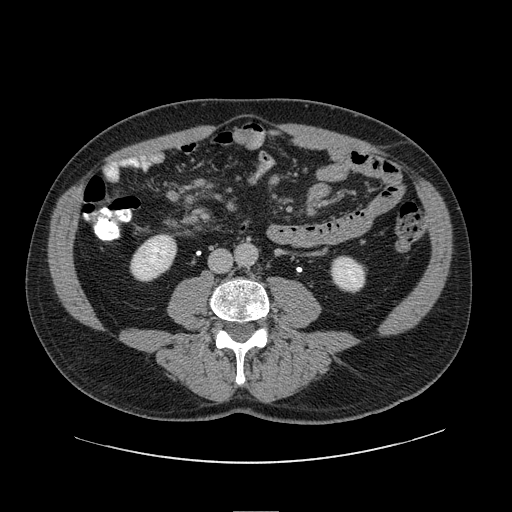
Picture 1: Axial slice of a delayed-phase CT, soft-tissue window.
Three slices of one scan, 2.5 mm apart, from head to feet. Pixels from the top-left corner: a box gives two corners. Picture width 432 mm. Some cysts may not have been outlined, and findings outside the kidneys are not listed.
| Finding | Details | Position |
|---|---|---|
| Right kidney | 4.7 cm in long axis | box x1=130 y1=234 x2=177 y2=282 |
| Left kidney | 3.5 × 2.9 cm | box x1=330 y1=255 x2=365 y2=292 |
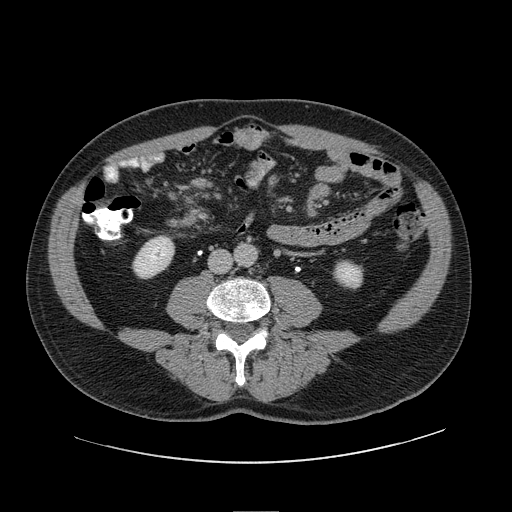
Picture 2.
| Finding | Details | Position |
|---|---|---|
| Right kidney | 4.3 × 2.8 cm | box x1=132 y1=236 x2=174 y2=278 |
| Left kidney | 2.9 × 2.3 cm | box x1=332 y1=260 x2=363 y2=289 |
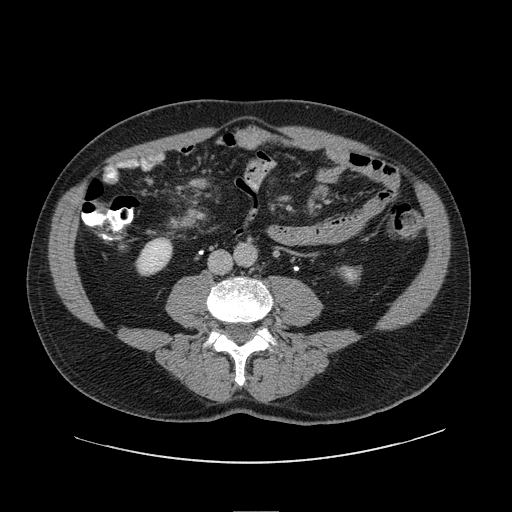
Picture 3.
| Finding | Details | Position |
|---|---|---|
| Right kidney | 4.0 × 2.5 cm | box x1=135 y1=237 x2=172 y2=275 |
| Left kidney | 2.2 × 1.5 cm | box x1=337 y1=265 x2=360 y2=284 |